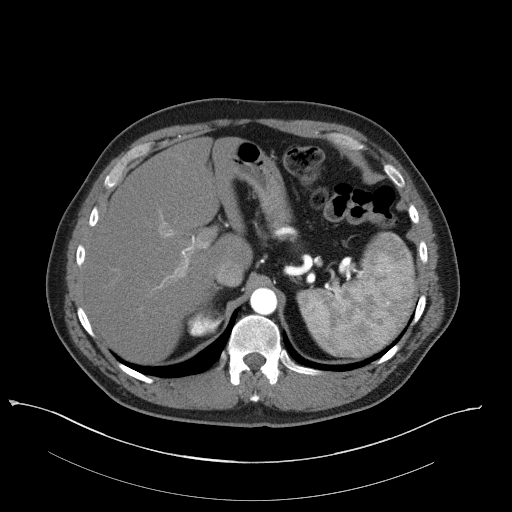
Contrast-enhanced CT (arterial phase), axial slice, soft-tissue window (W 400, L 50).
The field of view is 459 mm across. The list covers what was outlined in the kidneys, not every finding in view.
The picture shows a mass in the upper pole of the right kidney, 3.2 × 2.8 cm, mean 85 HU.
The mass in the upper pole of the right kidney proved to be clear cell RCC.